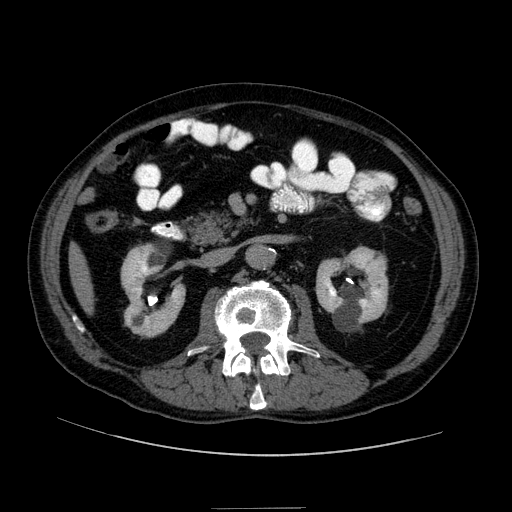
Picture 1: Axial slice of a contrast-enhanced CT, soft-tissue window.
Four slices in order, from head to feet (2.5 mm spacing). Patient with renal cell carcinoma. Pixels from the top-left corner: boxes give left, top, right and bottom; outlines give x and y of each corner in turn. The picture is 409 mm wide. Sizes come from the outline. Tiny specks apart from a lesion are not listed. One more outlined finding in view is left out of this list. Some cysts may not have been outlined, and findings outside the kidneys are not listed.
Edge of the cyst in the middle part of the right kidney (no. 1): 10 × 8 mm; <box>132 316 143 325</box>. Right kidney: <outline>148 242 152 249 145 259 148 267 163 266 163 270 172 270 156 280 145 282 146 289 151 293 154 290 153 288 159 289 157 306 161 305 165 295 171 291 170 285 177 277 181 277 186 290 185 300 174 324 161 334 145 338 133 333 124 325 123 312 129 301 120 284 120 269 131 247</outline>. The edge of the cyst in the middle part of the right kidney (no. 2) is seen (28 × 19 mm); <outline>160 238 169 239 172 245 172 249 167 256 164 264 160 266 148 267 146 263 146 259 147 256 153 249 149 242</outline>. A left renal cyst is seen (35 mm in long axis); <outline>358 292 357 298 361 309 358 320 359 328 358 330 353 331 338 330 332 321 333 312 342 303 346 295</outline>. The left kidney is seen (67 × 60 mm); <outline>358 246 363 246 385 254 387 259 386 273 389 289 386 312 376 319 362 324 359 329 362 309 358 299 358 292 345 295 331 314 319 305 316 298 315 278 318 265 323 259 342 257</outline>.
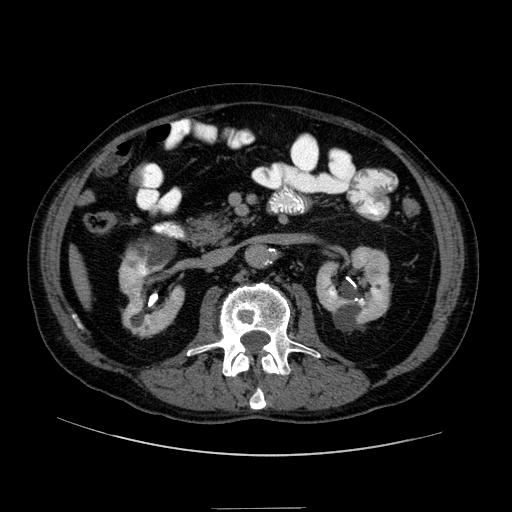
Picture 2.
Cyst in the middle part of the right kidney (no. 1): 12 × 10 mm; <box>131 315 143 326</box>. Right kidney: <outline>127 249 134 251 137 256 144 259 147 269 165 265 164 268 174 270 169 277 150 285 146 295 158 289 159 297 157 302 161 304 168 294 169 285 173 283 182 285 185 291 183 303 173 323 150 337 133 334 122 323 121 313 129 301 119 288 118 270</outline>. The picture shows a cyst in the middle part of the right kidney (no. 2), 39 × 28 mm; <outline>155 234 175 239 176 248 172 258 164 265 155 268 147 268 144 259 128 248 131 242</outline>. The picture shows a left renal cyst, 27 mm in long axis; <outline>351 301 355 301 360 304 361 309 360 313 356 318 358 325 357 328 349 331 346 330 344 331 337 328 332 318 333 312 340 305</outline>. The left kidney is seen (66 × 62 mm); <outline>364 246 386 254 389 260 391 295 385 314 358 328 357 318 361 313 360 304 354 300 344 302 331 314 317 298 315 280 323 262 334 258 341 264 343 255</outline>.
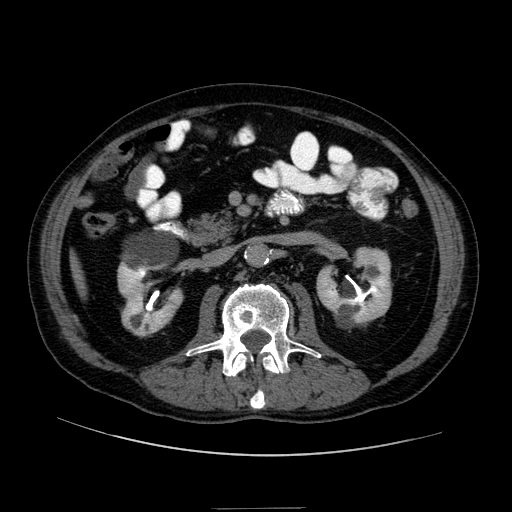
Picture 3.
The picture shows a cyst in the middle part of the right kidney (no. 1), 12 mm in long axis; <box>131 315 141 327</box>. The picture shows a cyst in the middle part of the right kidney (no. 2), 48 mm in long axis; <outline>146 229 170 232 176 235 178 243 176 260 165 269 130 268 120 256 124 240</outline>. The right kidney is seen; <outline>120 257 127 267 133 270 172 269 152 271 151 278 161 280 154 286 160 288 162 292 178 283 182 290 183 299 169 323 149 336 133 334 121 322 120 312 125 300 118 292 116 281</outline>. Left renal cyst: 24 × 20 mm; <outline>343 303 353 306 356 305 359 308 359 311 352 315 356 324 349 330 336 326 334 318 337 308</outline>. The picture shows the left kidney, <outline>365 246 387 251 391 261 391 303 388 311 361 326 356 325 353 317 360 310 359 306 343 302 333 315 318 299 315 286 319 269 331 261 337 268 337 275 333 277 338 284 341 284 347 273 359 283 357 276 361 268 354 268 351 262 343 257 352 256 357 248</outline>. A cyst in the middle part of the left kidney is seen (13 mm in long axis); <outline>368 265 374 265 379 269 379 274 377 277 371 278 365 273 364 269</outline>.
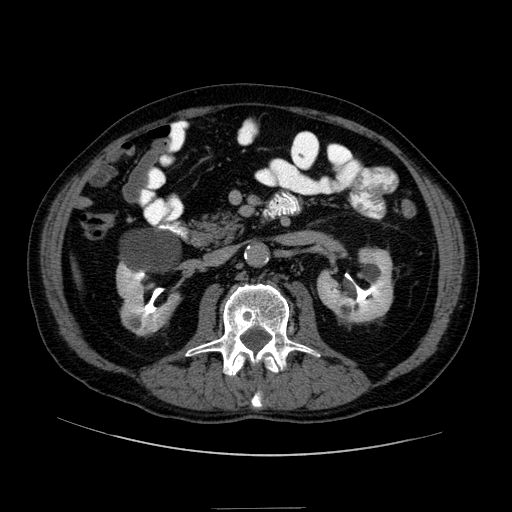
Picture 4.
The edge of the cyst in the middle part of the right kidney (no. 1) is seen (10 × 9 mm); <box>131 317 140 328</box>. The picture shows the right kidney, <outline>119 258 127 268 149 273 150 281 166 289 155 302 156 306 166 299 171 287 178 282 179 284 177 290 181 299 168 323 150 335 139 336 121 322 119 310 123 300 116 289</outline>. A cyst in the middle part of the right kidney (no. 2) is seen (51 × 39 mm); <outline>149 227 172 232 177 236 180 244 180 256 176 268 162 273 135 271 128 268 119 257 120 239 131 230</outline>. Outer part of the left renal cyst: 20 mm in long axis; <outline>344 304 351 306 352 309 347 317 351 323 349 327 339 324 337 318 340 314 340 306</outline>. Left kidney (part 1 of 2): <outline>365 246 387 250 392 263 393 297 388 311 384 316 365 323 352 323 348 318 352 309 351 306 344 303 340 306 337 316 318 298 316 290 317 277 321 270 330 267 331 262 335 262 337 268 336 273 332 276 339 283 343 282 347 270 357 284 366 288 369 283 376 282 381 271 372 262 359 267 357 259 358 251</outline>. The picture shows the left kidney (part 2 of 2), <box>357 271 363 279</box>. Cyst in the middle part of the left kidney: 17 × 15 mm; <outline>367 263 376 264 380 270 380 275 374 283 370 283 365 280 361 273 361 267</outline>.